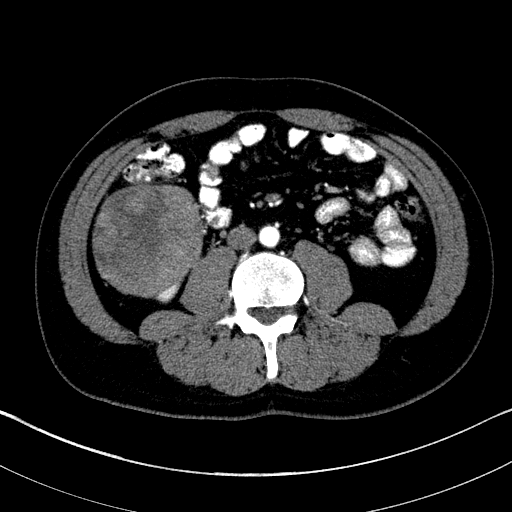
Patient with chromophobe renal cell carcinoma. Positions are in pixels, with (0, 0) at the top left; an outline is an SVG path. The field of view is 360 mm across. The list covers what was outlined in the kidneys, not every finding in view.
FINDINGS:
1. A mass in the right kidney is seen (8.6 cm in long axis, about 50 HU); outline M142 184L185 189L196 204L204 226L201 252L178 284L154 297H141L117 290L100 276L93 251V231L104 200L119 190Z.
2. The right kidney is seen (averaging 145 HU); outline M179 284L172 299L164 302L156 299V296L161 292Z.
Contrast-enhanced CT (arterial phase), axial slice, soft-tissue window (W 300, L 70).